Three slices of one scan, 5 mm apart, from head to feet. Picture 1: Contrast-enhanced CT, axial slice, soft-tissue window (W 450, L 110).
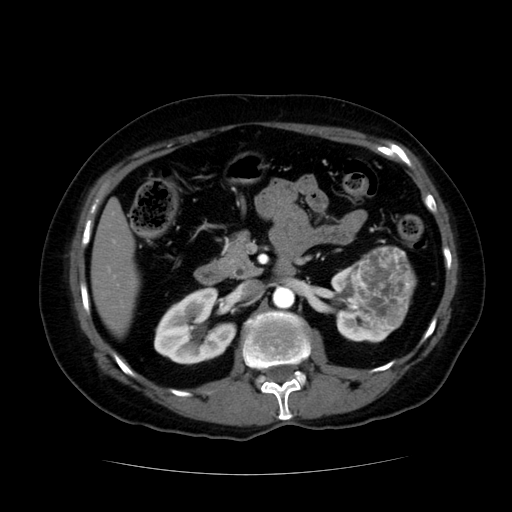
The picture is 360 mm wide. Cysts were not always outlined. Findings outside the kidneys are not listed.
- Right kidney: 61 × 49 mm
- Left kidney
- Tumor in the left kidney: 61 × 48 mm
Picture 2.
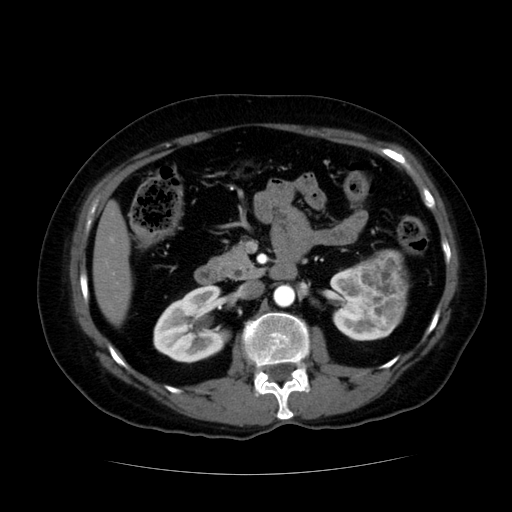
- Right kidney: 63 mm in long axis
- Left kidney
- Tumor in the left kidney: 56 × 41 mm
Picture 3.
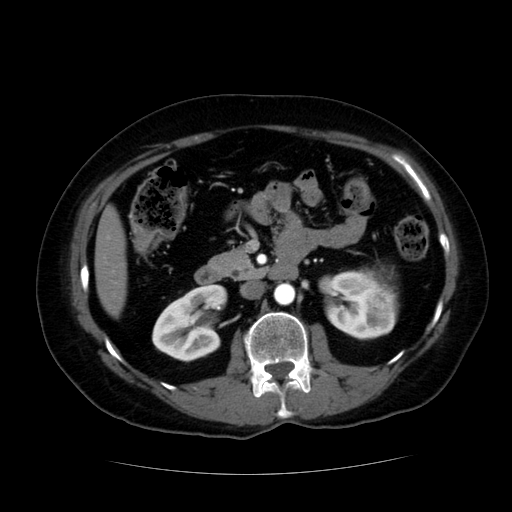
- Right kidney: 64 × 46 mm
- Left kidney
- Outer part of the tumor in the left kidney: 43 mm in long axis
Pathology of the tumor in the left kidney: renal cell carcinoma of the clear cell type.